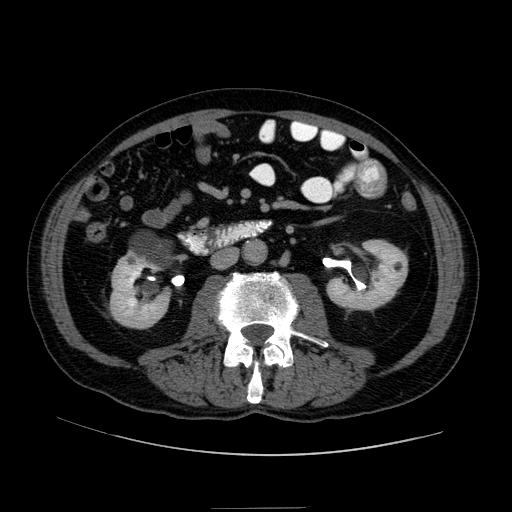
Picture 1: Axial slice of a contrast-enhanced CT, soft-tissue window (W 450, L 110).
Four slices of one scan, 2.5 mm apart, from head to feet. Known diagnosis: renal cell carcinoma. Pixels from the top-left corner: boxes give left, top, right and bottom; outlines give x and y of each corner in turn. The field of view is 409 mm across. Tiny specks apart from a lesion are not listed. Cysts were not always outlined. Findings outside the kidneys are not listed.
The right kidney is seen (66 × 55 mm); <outline>129 250 146 263 163 270 156 274 161 278 158 284 161 288 168 284 172 273 175 276 176 287 172 286 172 296 167 311 154 326 144 330 119 325 108 309 112 289 111 272 117 259</outline>. The picture shows a right renal cyst or adjoining cysts (no. 1), 40 × 25 mm, averaging 20 HU; <outline>143 229 151 231 160 239 171 240 173 243 172 252 174 256 171 267 162 269 147 263 145 260 136 256 129 249 129 241 137 231</outline>. The left kidney is seen (72 × 53 mm); <outline>368 239 383 239 407 254 406 280 395 297 372 311 351 311 338 306 329 298 326 286 332 276 342 274 352 284 344 269 335 268 339 260 347 255 353 265 363 265 360 257 351 252 352 247 360 247 361 242</outline>.
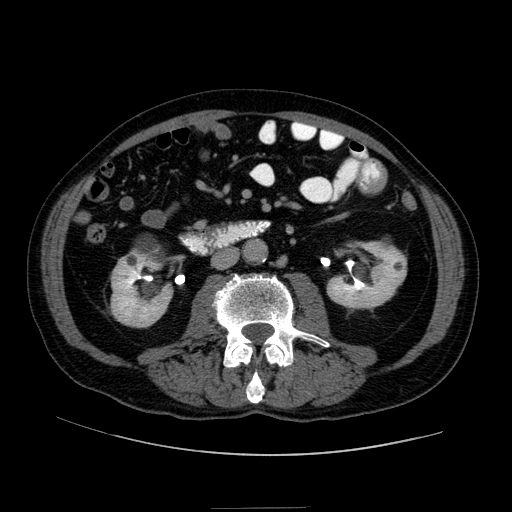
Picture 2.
The picture shows the right kidney (part 1 of 2), 65 mm in long axis; <outline>132 248 154 263 163 265 169 260 169 264 154 273 160 276 162 283 175 278 173 296 166 311 146 328 126 326 116 321 110 312 111 271 117 258</outline>. The right kidney (part 2 of 2) is seen; <box>166 266 174 277</box>. The picture shows the outer part of the right renal cyst (no. 1), 31 × 17 mm; <outline>144 234 152 235 161 244 168 260 163 264 154 262 147 258 145 254 139 253 133 248 135 239</outline>. The left kidney is seen (71 mm in long axis); <outline>351 240 379 240 382 247 388 249 393 245 407 258 407 273 402 284 391 299 371 310 348 309 333 301 326 291 327 282 332 275 346 271 344 263 349 255 339 257 337 254</outline>. A left renal cyst is seen (11 × 11 mm); <outline>388 235 391 238 392 244 388 248 385 248 382 247 380 240 382 237</outline>.
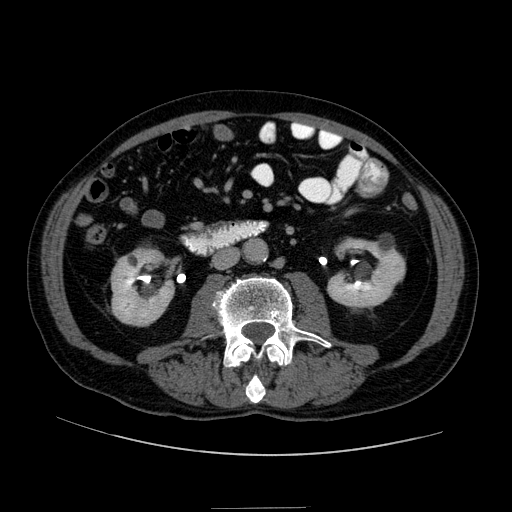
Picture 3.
The picture shows the right kidney, 67 × 54 mm; <outline>137 247 158 248 169 259 175 272 171 277 175 282 173 298 161 317 144 327 122 323 111 312 111 271 117 257</outline>. The outer part of the right renal cyst (no. 1) is seen (15 mm in long axis); <outline>147 240 152 245 156 247 156 248 155 249 150 248 147 249 141 248 138 246</outline>. The left kidney is seen (68 × 60 mm); <outline>346 238 376 241 381 254 388 252 395 246 405 258 406 271 403 280 395 286 389 299 372 308 347 307 331 299 327 292 331 275 342 269 352 274 356 268 349 266 350 254 340 259 334 253 335 246</outline>. Left renal cyst: 17 × 15 mm, about 15 HU; <outline>388 233 393 238 394 246 388 252 381 253 377 246 377 239 380 235</outline>.
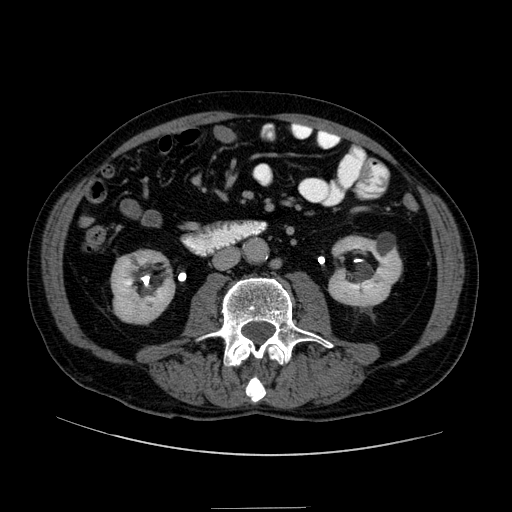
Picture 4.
The picture shows the edge of the right renal cyst (no. 2), 7 mm in long axis; <box>131 271 138 278</box>. The right kidney is seen (64 mm in long axis); <outline>139 249 152 249 164 254 169 260 176 286 167 307 146 325 123 322 112 309 110 278 116 258</outline>. Left kidney: 66 × 61 mm; <outline>348 236 376 239 376 253 381 257 396 246 403 262 401 277 393 285 389 297 372 307 346 305 332 299 328 291 335 262 354 272 356 267 352 260 359 257 373 268 377 267 376 259 369 252 365 255 345 254 342 263 333 258 331 252 333 245</outline>. A left renal cyst is seen (20 mm in long axis, mean 15 HU); <outline>386 232 394 236 395 245 391 251 381 256 377 253 377 237</outline>.